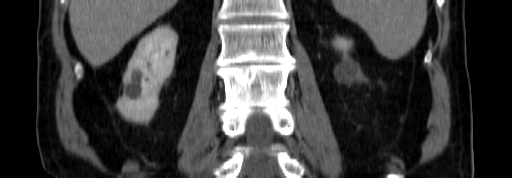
TECHNIQUE: Coronal reformat of a contrast-enhanced CT, soft-tissue window.
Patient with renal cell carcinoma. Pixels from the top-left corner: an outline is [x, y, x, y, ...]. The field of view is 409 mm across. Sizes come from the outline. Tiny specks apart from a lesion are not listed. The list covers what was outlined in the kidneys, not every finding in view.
FINDINGS:
1. A right renal cyst is seen (2.4 cm in long axis); outline [133, 72, 140, 72, 142, 88, 141, 95, 136, 99, 130, 99, 126, 95, 124, 87, 130, 83, 131, 75].
2. The right kidney is seen; outline [158, 25, 169, 25, 174, 28, 178, 37, 174, 71, 161, 88, 160, 102, 151, 121, 147, 124, 132, 124, 119, 115, 116, 108, 116, 100, 123, 92, 122, 79, 140, 38].
3. The picture shows the left kidney (part 1 of 2), 2.2 × 1.6 cm; outline [338, 34, 341, 35, 342, 37, 350, 38, 353, 42, 353, 48, 349, 54, 350, 58, 345, 59, 342, 61, 342, 56, 340, 53, 333, 49, 331, 44, 331, 40, 335, 35].
4. Left kidney (part 2 of 2): outline [359, 66, 366, 79, 365, 80, 357, 79, 360, 73].
5. The picture shows a cyst in the left kidney, 2.2 cm in long axis; outline [346, 59, 350, 59, 357, 63, 359, 74, 358, 78, 351, 83, 341, 83, 336, 80, 333, 72, 335, 66].